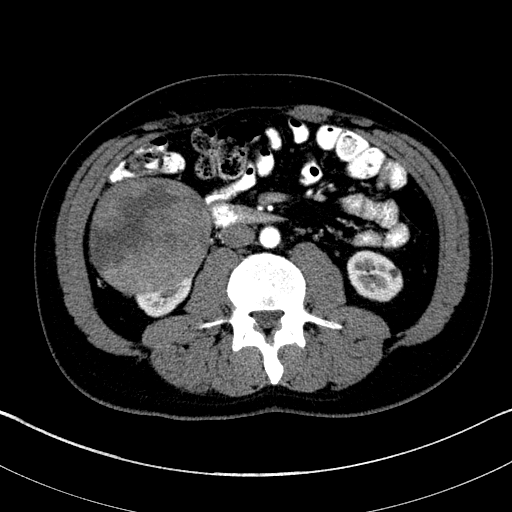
Picture 1: Axial slice of an arterial-phase CT, soft-tissue window.
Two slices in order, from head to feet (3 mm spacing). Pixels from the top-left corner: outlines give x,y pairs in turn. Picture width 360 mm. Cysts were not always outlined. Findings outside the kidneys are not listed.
FINDINGS:
1. Right renal mass: 90 × 85 mm; outline (143,178,168,179,185,184,202,198,211,224,210,241,199,267,192,276,170,289,131,295,115,289,100,276,91,261,90,254,93,214,102,193,119,182).
2. Right kidney: outline (192,277,186,297,164,315,155,317,148,315,135,300,135,295,170,290).
3. Left kidney: 42 × 31 mm; outline (368,251,388,259,395,267,389,269,389,275,395,278,400,272,402,283,400,289,393,297,384,301,360,294,351,283,348,271,348,262,351,256,358,252).
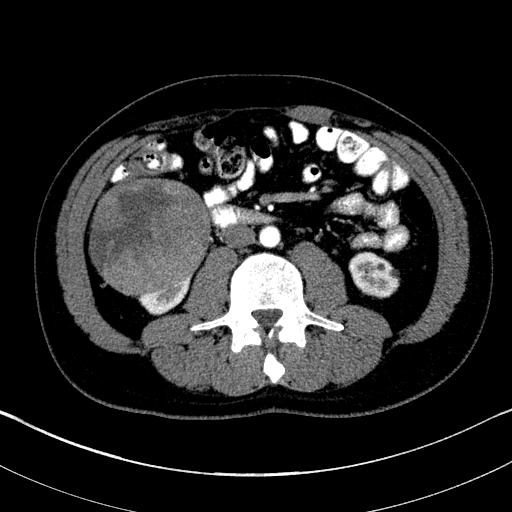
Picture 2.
FINDINGS:
1. A right renal mass is seen (90 × 84 mm); outline (165,179,185,184,202,200,210,224,210,239,205,255,191,276,175,286,142,293,137,297,120,292,104,281,88,250,93,215,103,193,118,183,131,180).
2. The right kidney is seen; outline (190,277,187,292,181,302,164,313,149,313,138,299,142,294,175,287).
3. The left kidney is seen (38 × 27 mm); outline (371,253,387,260,393,268,390,271,390,275,398,277,396,290,386,297,379,297,359,289,354,282,349,266,356,255).
IMPRESSION: The right renal mass proved to be chromophobe renal cell carcinoma.